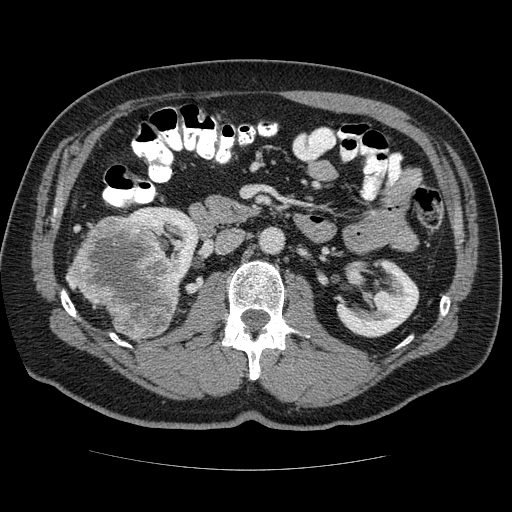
Picture 1: Contrast-enhanced CT (venous phase), axial slice, soft-tissue window.
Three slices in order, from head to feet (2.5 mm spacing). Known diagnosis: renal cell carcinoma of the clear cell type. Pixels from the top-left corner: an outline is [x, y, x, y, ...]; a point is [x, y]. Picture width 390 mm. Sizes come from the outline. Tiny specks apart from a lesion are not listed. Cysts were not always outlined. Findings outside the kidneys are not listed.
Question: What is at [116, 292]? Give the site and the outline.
Answer: Right renal mass, 99 mm in long axis; outline [130, 215, 148, 224, 173, 263, 179, 283, 179, 295, 168, 326, 157, 336, 134, 340, 117, 332, 104, 306, 92, 304, 69, 280, 68, 270, 88, 231, 101, 219, 110, 216].
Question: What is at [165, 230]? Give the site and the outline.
Answer: Right kidney; outline [147, 207, 166, 207, 182, 212, 194, 223, 197, 243, 190, 266, 180, 282, 172, 261, 168, 257, 172, 244, 169, 243, 164, 251, 151, 226, 131, 216, 132, 213].
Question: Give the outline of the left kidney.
Answer: Outline [385, 260, 394, 263, 417, 288, 418, 297, 415, 309, 399, 326, 380, 336, 367, 337, 352, 332, 338, 315, 339, 298, 346, 300, 348, 307, 371, 309, 363, 291, 371, 295, 375, 290, 374, 284, 376, 281, 380, 287, 388, 287, 384, 282, 387, 275, 380, 263].
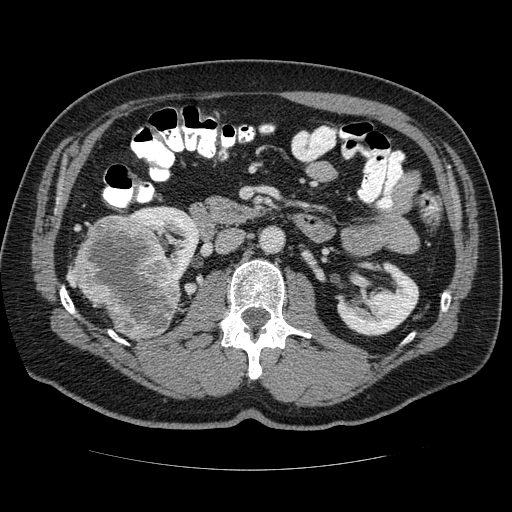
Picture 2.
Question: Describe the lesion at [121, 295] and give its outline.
Answer: Right renal mass, 100 mm in long axis; outline [109, 215, 131, 215, 148, 224, 159, 238, 178, 275, 178, 304, 167, 328, 157, 336, 134, 340, 117, 332, 105, 308, 93, 305, 71, 279, 70, 270, 89, 227, 98, 219].
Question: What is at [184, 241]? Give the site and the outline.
Answer: Right kidney; outline [165, 206, 183, 211, 193, 221, 198, 230, 198, 241, 180, 278, 168, 257, 172, 245, 168, 245, 165, 252, 153, 229, 131, 214, 147, 207].
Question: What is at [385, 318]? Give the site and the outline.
Answer: Left kidney; outline [385, 263, 395, 266, 415, 282, 418, 292, 415, 306, 404, 321, 385, 333, 367, 335, 356, 332, 346, 325, 338, 311, 340, 296, 350, 300, 359, 293, 361, 286, 367, 294, 383, 288, 393, 289, 392, 279, 384, 270].
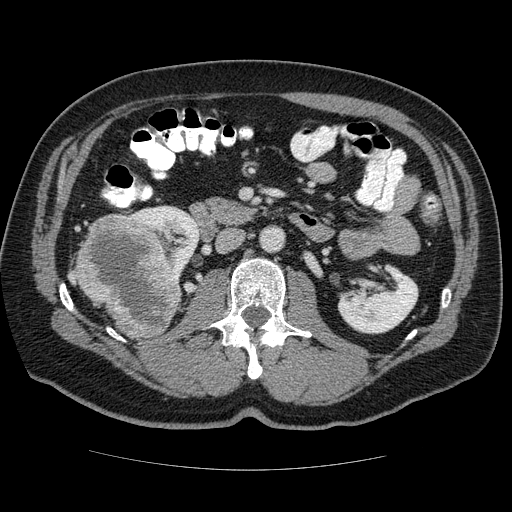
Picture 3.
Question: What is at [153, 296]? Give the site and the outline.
Answer: Right renal mass, 101 mm in long axis; outline [109, 214, 133, 215, 150, 225, 159, 236, 178, 274, 181, 293, 179, 304, 166, 330, 157, 336, 133, 339, 116, 330, 114, 320, 103, 305, 94, 304, 77, 283, 74, 269, 78, 251, 90, 224, 98, 218].
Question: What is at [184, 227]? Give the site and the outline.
Answer: Right kidney; outline [171, 206, 185, 211, 194, 221, 198, 230, 198, 241, 179, 276, 155, 230, 132, 214, 146, 208].
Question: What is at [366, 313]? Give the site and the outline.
Answer: Left kidney; outline [386, 265, 398, 269, 414, 280, 417, 289, 414, 306, 404, 320, 385, 332, 365, 333, 355, 330, 338, 309, 340, 296, 345, 292, 361, 288, 368, 293, 392, 288, 392, 281, 385, 270].